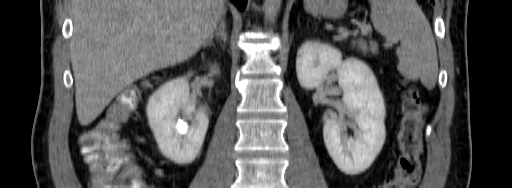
TECHNIQUE: Coronal reformat of a contrast-enhanced CT, soft-tissue window.
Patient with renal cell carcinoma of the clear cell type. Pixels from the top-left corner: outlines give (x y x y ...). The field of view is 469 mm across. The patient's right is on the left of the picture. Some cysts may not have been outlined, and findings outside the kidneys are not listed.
FINDINGS:
1. Right kidney: 100 × 60 mm; outline (208 63 217 63 219 75 212 79 210 86 201 88 200 99 205 104 208 123 201 148 191 162 179 165 161 154 147 122 148 98 163 82 187 71 196 71 196 75 204 76 208 72).
2. Left kidney: 133 × 63 mm; outline (304 41 323 41 337 47 344 57 357 57 367 63 377 79 386 107 386 135 377 157 362 173 343 173 328 154 323 134 323 117 327 101 318 92 303 89 296 74 296 52).